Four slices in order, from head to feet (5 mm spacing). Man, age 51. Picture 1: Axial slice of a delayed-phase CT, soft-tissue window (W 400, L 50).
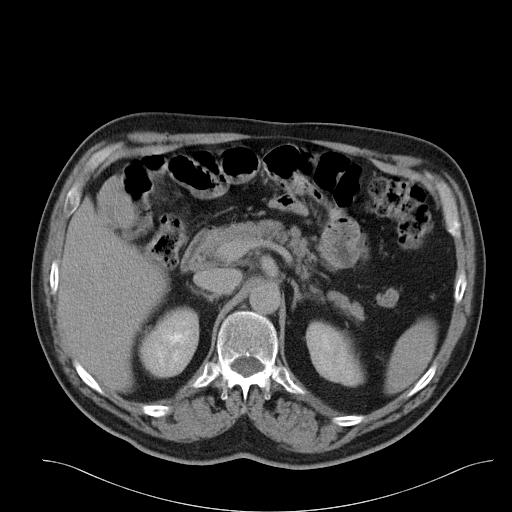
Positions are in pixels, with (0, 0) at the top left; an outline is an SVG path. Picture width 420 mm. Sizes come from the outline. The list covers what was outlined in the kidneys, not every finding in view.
- Right kidney: 64 mm in long axis; outline M188 307L197 314V347L182 372L166 378L155 377L144 368L139 357L140 341L144 332L167 311Z
- Left kidney: 66 × 38 mm; outline M311 321H322L346 331L364 371L362 383L348 386L326 379L317 372L305 339L306 329Z
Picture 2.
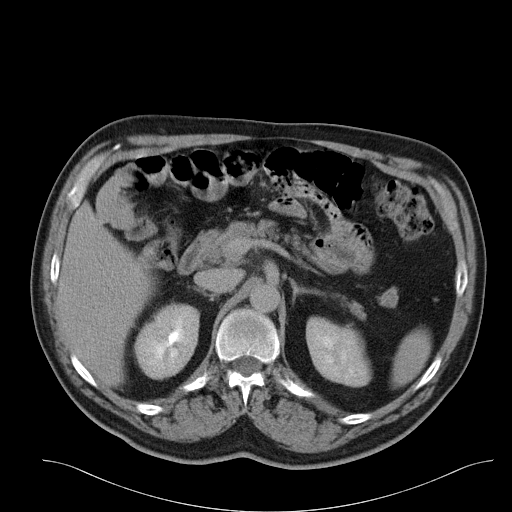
- Right kidney: 69 × 48 mm; outline M167 304L193 306L199 313L197 344L193 354L175 375L160 379L150 378L139 367L134 356V343L140 328L157 309Z
- Left kidney: 73 × 46 mm; outline M310 316L324 317L337 325H351L357 330L364 341L371 370V378L367 384L358 387L347 386L325 378L315 369L305 338L306 323Z
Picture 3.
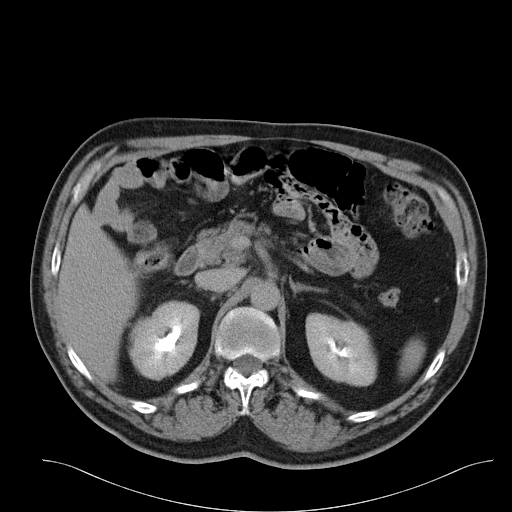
- Right kidney: 73 × 54 mm; outline M171 300L195 305L199 312L197 342L186 364L175 373L159 379L140 375L128 351V336L134 321L141 316L151 314L157 305Z
- Left kidney: 78 mm in long axis; outline M311 313L331 315L341 320H352L367 329L377 358V374L373 382L365 386L337 382L326 377L315 367L305 335L307 315Z
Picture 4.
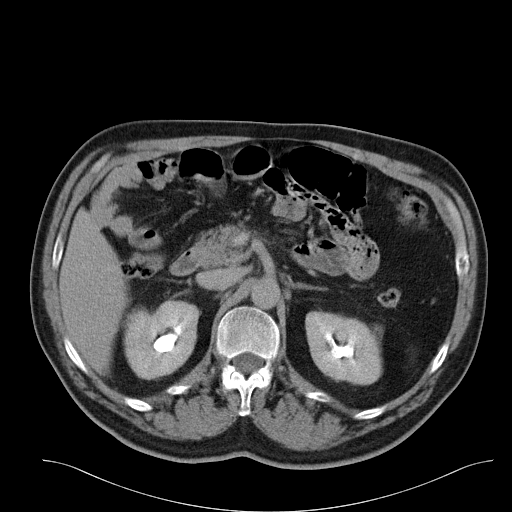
- Right kidney: 76 mm in long axis; outline M169 299L194 304L199 312L197 336L186 362L173 373L159 378L138 377L124 352L123 333L127 316L140 307L149 312L154 311Z
- Left kidney: 79 × 54 mm; outline M312 311L356 318L364 322L370 335L379 341L382 370L379 378L367 385H359L344 380L336 381L325 376L311 356L304 326L305 315Z